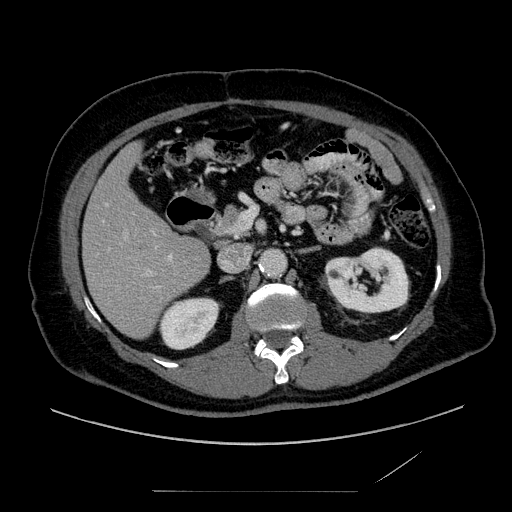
Picture 1: Axial slice of a contrast-enhanced CT, soft-tissue window (W 400, L 90).
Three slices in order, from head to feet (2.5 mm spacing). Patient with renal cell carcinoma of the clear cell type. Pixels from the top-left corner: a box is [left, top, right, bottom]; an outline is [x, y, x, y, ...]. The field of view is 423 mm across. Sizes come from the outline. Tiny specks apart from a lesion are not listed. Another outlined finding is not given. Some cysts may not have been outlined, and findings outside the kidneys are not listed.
Right kidney: 5.6 cm in long axis, averaging 180 HU; outline [206, 297, 218, 302, 217, 318, 201, 342, 184, 349, 173, 349, 163, 342, 159, 329, 163, 311, 175, 301]. The picture shows the left kidney, 7.5 × 5.7 cm; outline [376, 247, 398, 255, 408, 276, 408, 299, 398, 308, 379, 312, 353, 310, 344, 307, 331, 293, 325, 267, 331, 259, 356, 257].
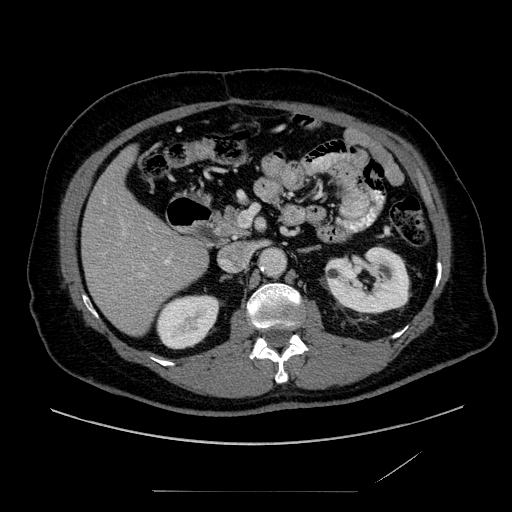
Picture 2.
The picture shows the right kidney, 5.8 × 4.2 cm, averaging 180 HU; outline [204, 294, 218, 300, 219, 307, 216, 319, 201, 341, 190, 347, 174, 349, 160, 340, 156, 323, 165, 303, 178, 297]. The picture shows the left kidney, 7.5 × 5.7 cm, averaging 170 HU; outline [374, 247, 388, 249, 402, 258, 408, 274, 408, 299, 405, 305, 395, 309, 371, 313, 350, 309, 336, 300, 329, 290, 324, 269, 329, 260, 345, 257, 351, 260, 362, 258, 364, 252]. The edge of the cyst in the left kidney is seen (1.1 × 0.6 cm); box [381, 267, 390, 278].
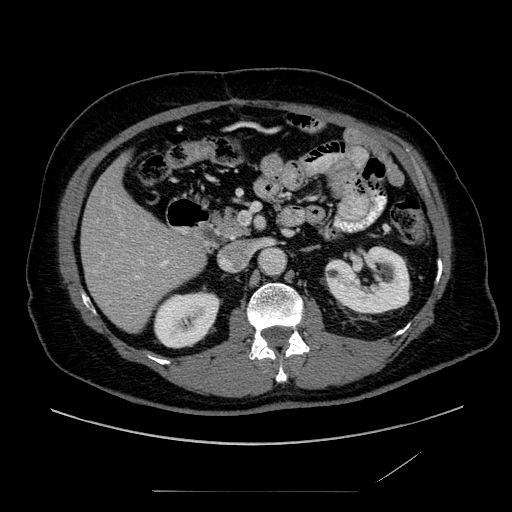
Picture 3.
The picture shows the right kidney, 6.1 × 4.4 cm, averaging 180 HU; outline [201, 291, 212, 293, 218, 297, 219, 307, 211, 327, 202, 339, 191, 346, 180, 348, 167, 347, 155, 336, 153, 323, 156, 311, 169, 297, 174, 294]. Left kidney: 7.5 cm in long axis, about 175 HU; outline [372, 247, 384, 247, 398, 253, 405, 261, 409, 280, 408, 302, 399, 308, 377, 313, 365, 313, 343, 305, 329, 290, 325, 278, 326, 264, 333, 260, 343, 260, 351, 264]. Cyst in the left kidney: 1.6 × 1.0 cm; outline [382, 264, 390, 266, 393, 272, 392, 280, 388, 282, 383, 280, 380, 266].